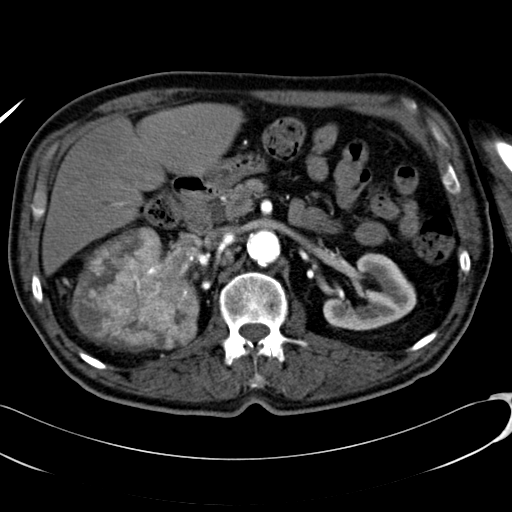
Picture 1: Axial slice of a contrast-enhanced CT (arterial phase), soft-tissue window.
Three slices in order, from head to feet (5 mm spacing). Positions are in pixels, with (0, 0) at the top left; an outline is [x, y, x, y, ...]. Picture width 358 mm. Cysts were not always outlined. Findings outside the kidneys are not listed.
- Tumor in the right kidney: 100 × 92 mm; outline [144, 226, 157, 232, 164, 250, 173, 249, 179, 243, 189, 243, 193, 248, 189, 277, 198, 300, 196, 332, 193, 340, 171, 349, 150, 348, 135, 352, 113, 349, 80, 334, 69, 306, 79, 273, 83, 269, 87, 255, 127, 228]
- Left kidney: 66 mm in long axis; outline [367, 253, 381, 254, 389, 258, 413, 286, 416, 300, 413, 309, 399, 319, 378, 327, 351, 329, 335, 326, 326, 321, 323, 312, 324, 302, 329, 297, 331, 287, 336, 284, 342, 288, 352, 307, 366, 305, 366, 300, 357, 296, 346, 273, 351, 267, 355, 266, 358, 257]
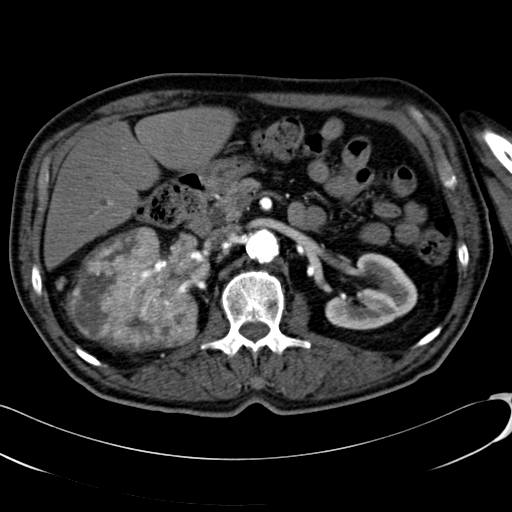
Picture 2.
- Tumor in the right kidney: 103 × 90 mm; outline [140, 226, 152, 228, 158, 236, 162, 251, 167, 250, 176, 243, 193, 241, 189, 281, 190, 293, 197, 306, 197, 330, 191, 341, 171, 348, 143, 351, 108, 349, 99, 342, 80, 334, 70, 320, 65, 305, 66, 297, 76, 283, 75, 273, 85, 256, 100, 243]
- Left kidney: 66 × 52 mm; outline [366, 253, 380, 254, 393, 260, 415, 287, 416, 300, 414, 307, 393, 321, 378, 327, 355, 329, 331, 324, 325, 314, 327, 301, 337, 295, 339, 291, 353, 297, 352, 304, 357, 306, 360, 303, 356, 298, 357, 285, 378, 287, 368, 278, 347, 274, 355, 266, 358, 257]
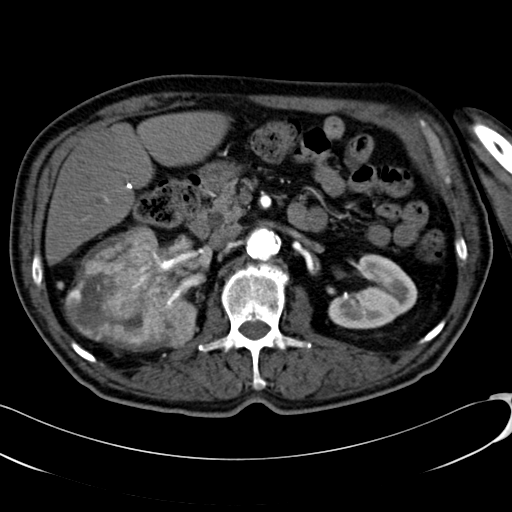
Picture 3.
- Tumor in the right kidney: 102 × 91 mm; outline [137, 225, 150, 227, 160, 246, 178, 241, 189, 242, 190, 246, 185, 255, 188, 259, 186, 297, 196, 308, 196, 328, 189, 341, 177, 348, 163, 346, 147, 351, 115, 349, 103, 342, 80, 334, 66, 319, 64, 299, 74, 284, 81, 260, 98, 243]
- Left kidney: 65 mm in long axis; outline [374, 254, 388, 258, 412, 279, 416, 289, 414, 304, 390, 322, 371, 328, 351, 328, 341, 326, 330, 319, 328, 308, 331, 299, 345, 291, 357, 292, 371, 284, 355, 272, 355, 266, 361, 256]
Pathology of the tumor in the right kidney: clear cell RCC.